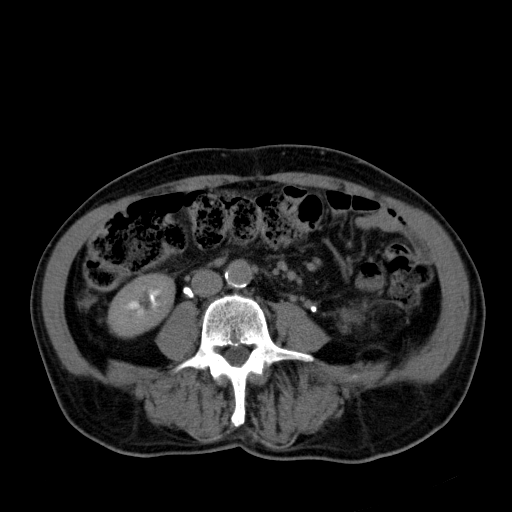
Picture 1: Axial slice of a delayed-phase CT, soft-tissue window (W 400, L 90).
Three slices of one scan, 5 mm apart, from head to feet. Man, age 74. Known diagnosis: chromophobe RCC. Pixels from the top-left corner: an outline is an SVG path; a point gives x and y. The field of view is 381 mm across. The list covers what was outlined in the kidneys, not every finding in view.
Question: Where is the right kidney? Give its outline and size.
Answer: Outline M160 272L173 278L175 290L172 307L160 324L133 338H122L110 333L107 323L109 304L124 284L137 276Z, 62 × 40 mm, averaging 90 HU.
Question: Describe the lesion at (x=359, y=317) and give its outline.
Answer: Edge of the mass in the left kidney, 32 × 20 mm; outline M365 298L367 299L371 303V305L365 313V317L361 325H358L352 324L349 332L347 333H342L338 326L340 317L337 311L343 307L350 306L352 303L358 304L361 302Z.
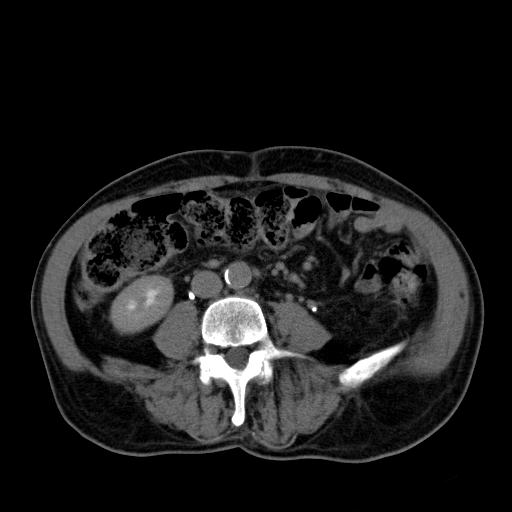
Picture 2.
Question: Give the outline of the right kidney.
Answer: Outline M157 274L170 278L173 289L172 302L158 322L131 334H120L114 330L109 318L110 308L124 286L145 275Z, 56 mm in long axis, about 90 HU.
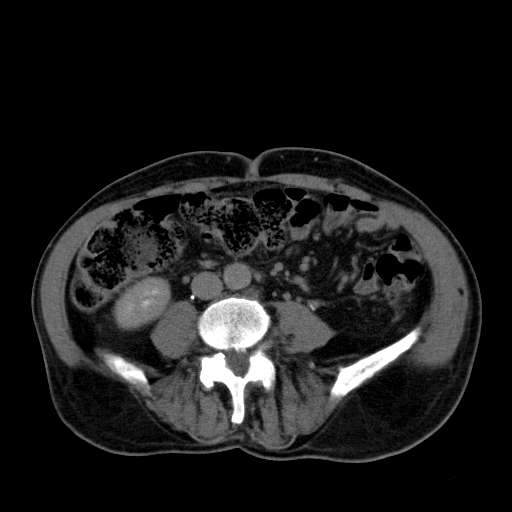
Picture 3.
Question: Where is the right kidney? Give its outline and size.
Answer: Outline M148 276L167 279L170 299L162 314L154 321L134 330L118 328L112 310L119 294L135 281Z, 52 mm in long axis, mean 85 HU.